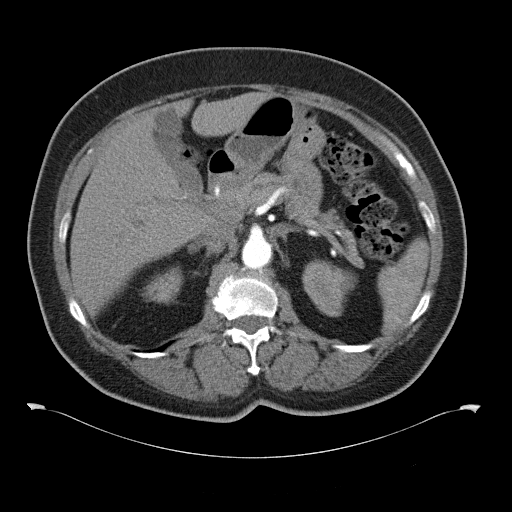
Picture 1: Contrast-enhanced CT, axial slice, soft-tissue window.
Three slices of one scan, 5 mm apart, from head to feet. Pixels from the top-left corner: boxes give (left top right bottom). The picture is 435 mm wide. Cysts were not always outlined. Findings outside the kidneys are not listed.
FINDINGS:
1. The picture shows the right kidney, 38 × 26 mm; box (143 268 182 303).
2. The left kidney is seen (52 × 43 mm); box (302 260 355 316).
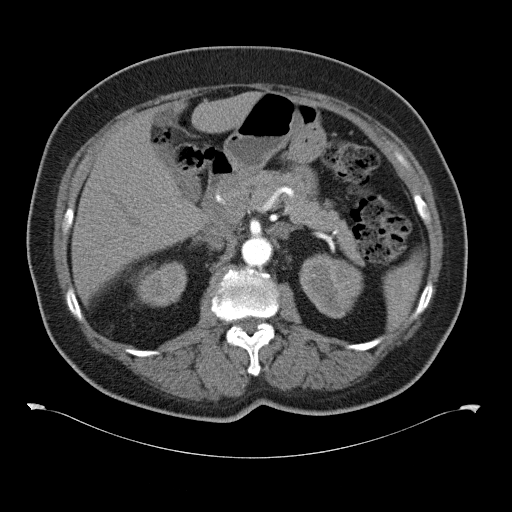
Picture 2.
FINDINGS:
1. The right kidney is seen (48 × 39 mm); box (135 261 186 306).
2. Left kidney: 59 mm in long axis; box (299 253 363 318).
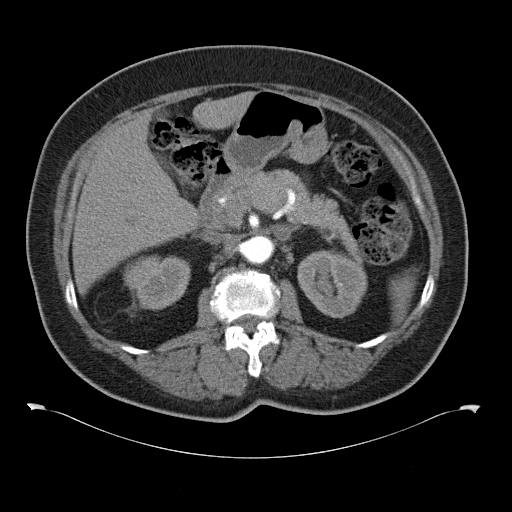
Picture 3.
FINDINGS:
1. The picture shows the right kidney, 58 × 47 mm; box (124 254 190 310).
2. The left kidney is seen (63 mm in long axis); box (298 250 366 317).